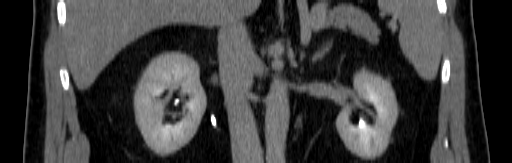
Delayed-phase CT, coronal reformat, soft-tissue window.
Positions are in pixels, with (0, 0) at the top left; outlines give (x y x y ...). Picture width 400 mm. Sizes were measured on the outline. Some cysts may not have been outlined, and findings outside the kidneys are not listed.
| Finding | Details | Position |
|---|---|---|
| Right kidney | 84 × 58 mm | outline (164 51 180 51 193 58 198 64 206 104 204 114 191 140 176 152 168 156 159 156 146 145 135 123 134 87 152 58) |
| Left kidney | 73 × 50 mm | outline (363 67 390 80 398 110 386 149 372 159 363 159 350 152 335 123 342 106 350 100 353 74) |